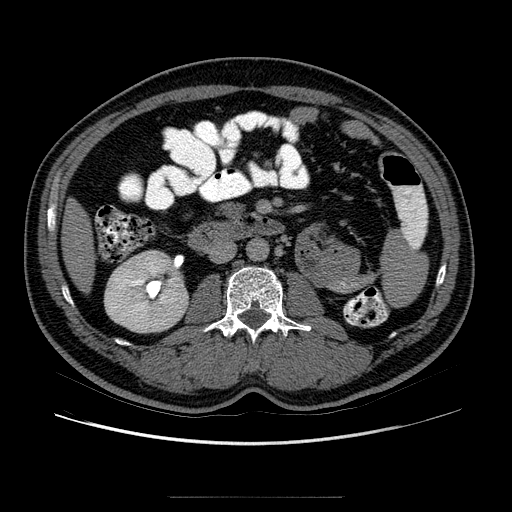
Picture 1: Delayed-phase CT, axial slice, soft-tissue window, mean of 5 thin slices.
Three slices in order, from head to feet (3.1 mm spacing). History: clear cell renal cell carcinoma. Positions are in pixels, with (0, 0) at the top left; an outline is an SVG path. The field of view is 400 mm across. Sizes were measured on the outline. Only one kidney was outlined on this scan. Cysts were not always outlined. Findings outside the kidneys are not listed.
The picture shows the right kidney, 68 × 65 mm; outline M155 250L168 254L174 266L180 270L188 302L180 320L170 327L155 332H134L115 323L109 317L104 304L106 286L109 276L119 265L140 252Z.
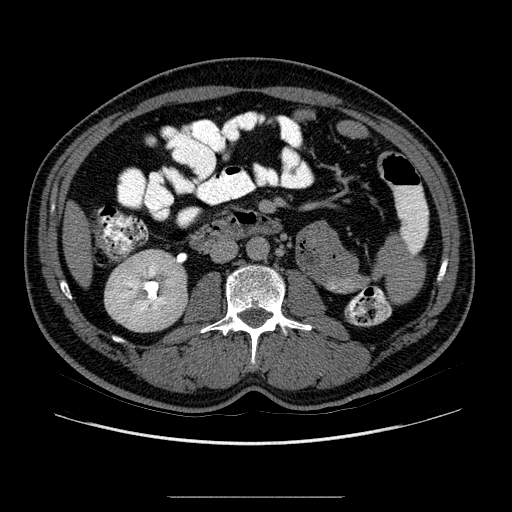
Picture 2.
The picture shows the right kidney, 69 × 62 mm; outline M150 249L161 250L172 254L186 274L185 306L179 319L162 329L146 332L131 330L109 315L104 302L107 281L112 270L132 254Z.
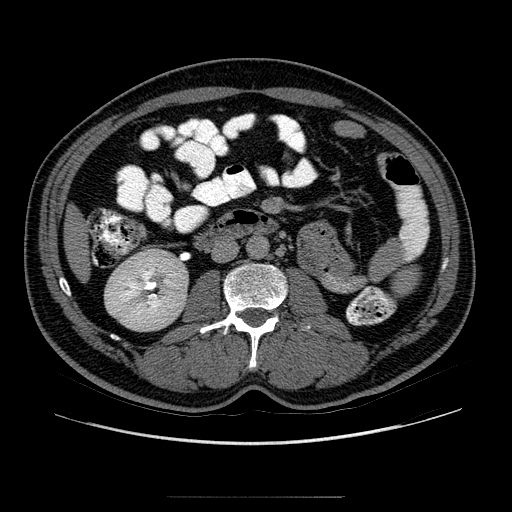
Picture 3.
The right kidney is seen (70 × 62 mm); outline M148 249L170 252L184 265L188 276L186 298L180 315L173 322L151 331L133 330L117 322L109 315L104 301L105 287L111 273L134 253Z.